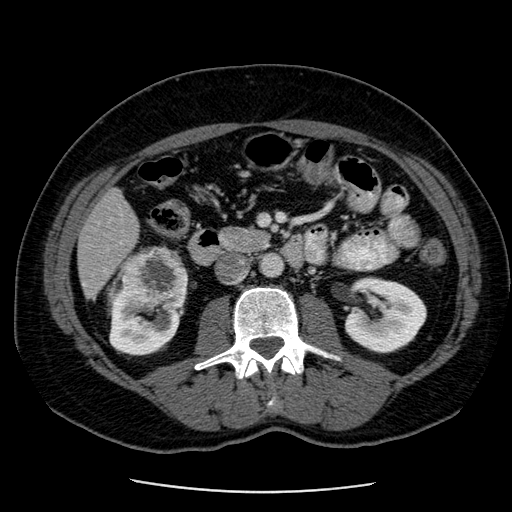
Picture 1: Axial slice of a contrast-enhanced CT, soft-tissue window.
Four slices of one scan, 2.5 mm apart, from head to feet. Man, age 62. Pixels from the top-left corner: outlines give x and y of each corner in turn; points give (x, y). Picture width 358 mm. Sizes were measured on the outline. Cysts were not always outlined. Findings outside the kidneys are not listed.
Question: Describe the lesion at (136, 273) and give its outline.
Answer: Tumor in the right kidney, 57 × 41 mm; <outline>148 247 166 247 177 252 187 273 185 286 180 294 145 309 124 305 109 295 108 287 129 255</outline>.
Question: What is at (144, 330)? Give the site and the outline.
Answer: Right kidney; <outline>188 277 183 312 171 341 158 351 145 355 121 353 113 348 108 337 112 299 135 310 151 309 180 294</outline>.
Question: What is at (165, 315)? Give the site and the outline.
Answer: Cyst in the lower pole of the right kidney, 15 × 12 mm; <outline>161 312 166 312 170 315 170 325 163 330 154 329 153 322 155 316</outline>.
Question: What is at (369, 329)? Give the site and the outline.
Answer: Left kidney, 59 × 55 mm; <outline>365 278 376 278 397 282 409 287 423 300 426 309 426 318 412 341 399 349 382 353 369 350 346 334 345 320 351 306 357 306 363 309 371 320 380 314 385 305 384 299 378 295 369 291 354 292 353 285 356 281</outline>.
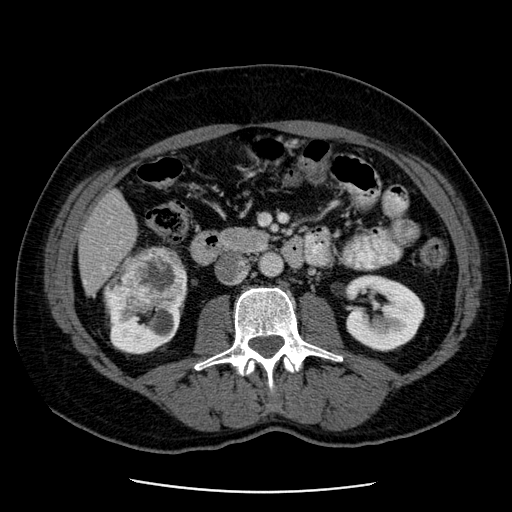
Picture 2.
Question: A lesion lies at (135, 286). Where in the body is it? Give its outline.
Answer: Tumor in the right kidney, 63 mm in long axis; <outline>148 247 163 247 176 251 186 272 180 295 145 311 126 308 111 310 106 308 103 288 125 258</outline>.
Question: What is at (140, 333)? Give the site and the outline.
Answer: Right kidney; <outline>187 277 187 292 179 325 171 341 142 354 131 354 115 349 109 338 107 309 145 312 158 307 181 294</outline>.
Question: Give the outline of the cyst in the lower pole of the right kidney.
Answer: <outline>161 308 171 312 173 318 173 327 170 333 163 336 155 334 150 326 155 312</outline>, 20 × 17 mm.
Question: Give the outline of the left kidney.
Answer: <outline>364 276 379 276 409 287 421 300 424 308 423 319 413 338 395 349 386 351 372 349 353 338 346 327 346 317 350 306 364 308 371 317 381 313 386 300 379 293 368 292 358 294 353 300 347 298 346 287 353 280</outline>, 59 × 51 mm.
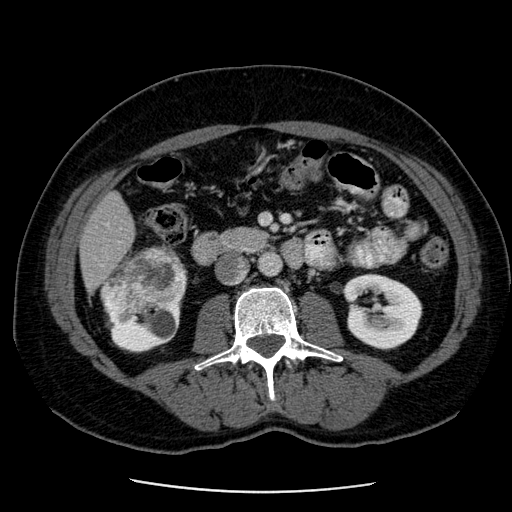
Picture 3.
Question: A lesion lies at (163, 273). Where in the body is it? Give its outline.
Answer: Tumor in the right kidney, 64 × 42 mm; <outline>150 247 161 247 175 252 186 271 186 277 181 292 174 299 146 312 105 311 100 295 101 287 125 258</outline>.
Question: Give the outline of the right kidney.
Answer: <outline>187 279 179 324 172 340 140 353 124 351 114 345 110 337 106 312 146 313 174 299 181 293</outline>.
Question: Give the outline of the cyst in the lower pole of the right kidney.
Answer: <outline>159 309 164 309 170 312 175 322 175 328 173 334 165 338 154 335 149 329 149 321 151 315</outline>, 22 mm in long axis.
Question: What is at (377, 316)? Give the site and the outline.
Answer: Left kidney, 60 × 50 mm; <outline>364 275 378 275 410 288 422 307 421 318 414 335 395 348 374 348 354 336 347 326 349 303 344 295 346 282</outline>.
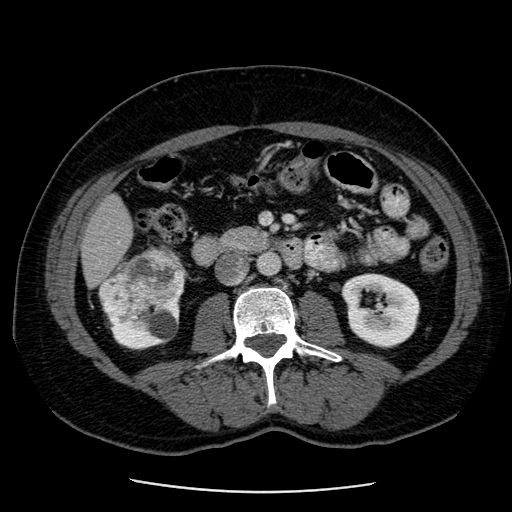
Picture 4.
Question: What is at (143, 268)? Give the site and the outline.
Answer: Tumor in the right kidney, 65 × 40 mm; <outline>149 248 170 250 179 258 185 270 185 277 176 294 165 303 153 306 146 311 118 316 106 315 103 311 98 290 120 263</outline>.
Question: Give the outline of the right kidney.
Answer: <outline>185 278 179 300 178 325 173 314 164 308 151 313 147 322 151 336 171 340 142 350 124 348 116 343 109 328 107 316 135 315 146 311 153 306 163 305 176 295</outline>.
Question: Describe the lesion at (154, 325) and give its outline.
Answer: Cyst in the lower pole of the right kidney, 23 × 21 mm; <outline>159 309 164 309 171 312 176 321 176 333 170 339 155 337 149 333 147 322 149 316</outline>.
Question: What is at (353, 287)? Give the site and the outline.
Answer: Left kidney, 60 mm in long axis; <outline>365 273 376 273 411 288 419 305 412 335 402 342 385 348 357 337 349 324 347 306 342 294 345 281</outline>.
The tumor in the right kidney proved to be clear cell RCC.